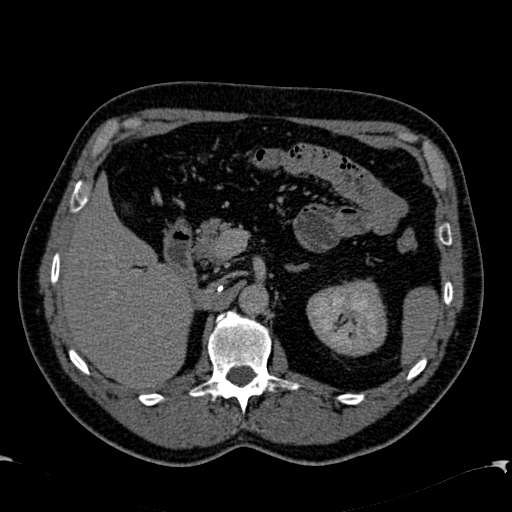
Axial slice of a delayed-phase CT, soft-tissue window (W 450, L 110), mean of 3 thin slices.
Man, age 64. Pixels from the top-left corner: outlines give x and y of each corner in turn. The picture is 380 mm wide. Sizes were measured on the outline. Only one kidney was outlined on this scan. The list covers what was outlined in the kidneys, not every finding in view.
[{"finding": "left kidney", "details": "65 × 60 mm, mean 105 HU", "outline": "<outline>357 279 370 279 378 288 385 308 387 327 384 341 374 351 364 355 336 353 318 340 306 313 307 302 314 293 328 286</outline>"}]